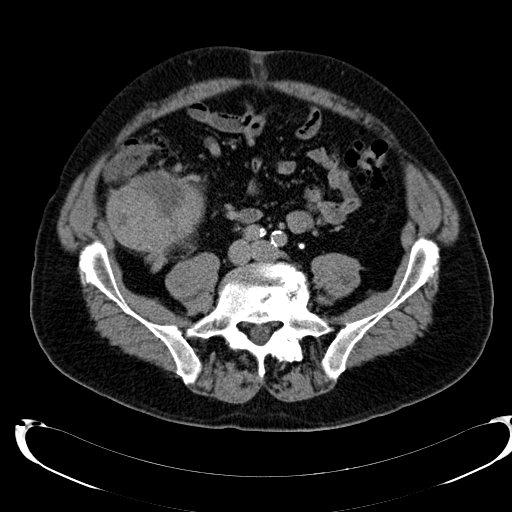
Picture 1: Contrast-enhanced CT (delayed phase), axial slice, soft-tissue window (W 360, L 60).
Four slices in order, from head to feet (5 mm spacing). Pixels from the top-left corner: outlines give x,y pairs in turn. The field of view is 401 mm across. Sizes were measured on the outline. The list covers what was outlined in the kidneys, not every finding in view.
- Tumor in the right kidney: 8.0 cm in long axis; outline (153,170,165,170,181,178,194,175,202,188,204,211,189,243,172,245,156,256,129,248,116,240,105,216,110,190,120,188,137,175)
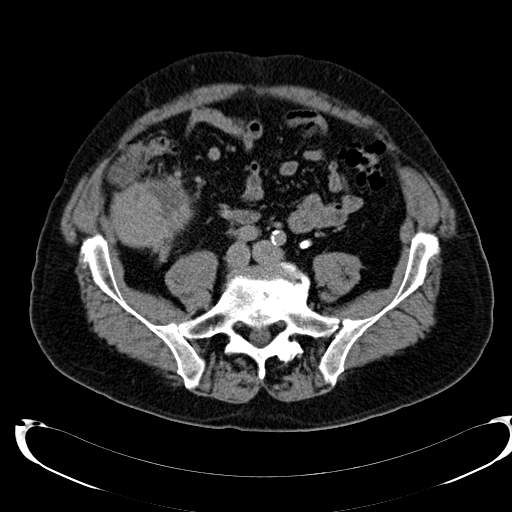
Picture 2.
- Edge of the tumor in the right kidney: 6.7 × 5.6 cm; outline (170,176,180,180,191,198,192,214,188,223,169,243,158,249,146,246,135,247,124,244,117,237,109,215,115,192,121,191,135,182)
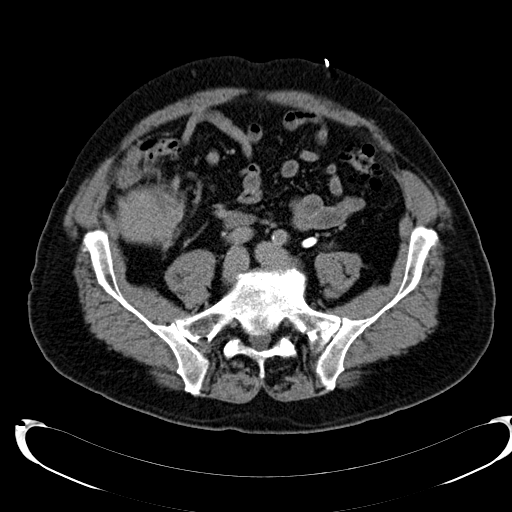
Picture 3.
- Edge of the tumor in the right kidney: 6.0 × 4.8 cm; outline (159,184,172,185,178,191,184,193,183,215,169,238,149,244,127,241,122,237,116,219,119,196,135,188)
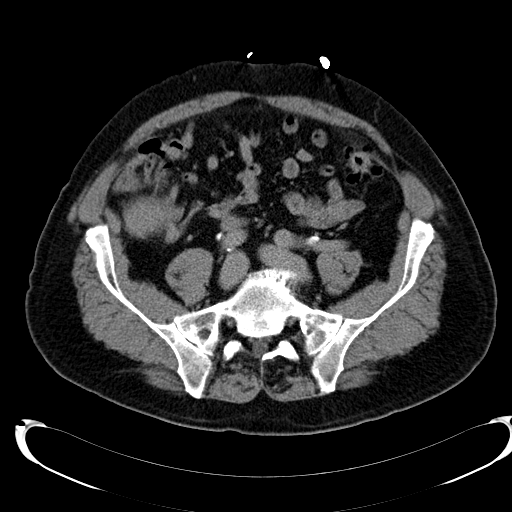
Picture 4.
- Edge of the tumor in the right kidney: 4.7 cm in long axis; outline (140,196,159,198,168,196,182,212,179,219,169,228,145,237,132,236,125,230,123,214,124,205)
The tumor in the right kidney proved to be clear cell RCC.